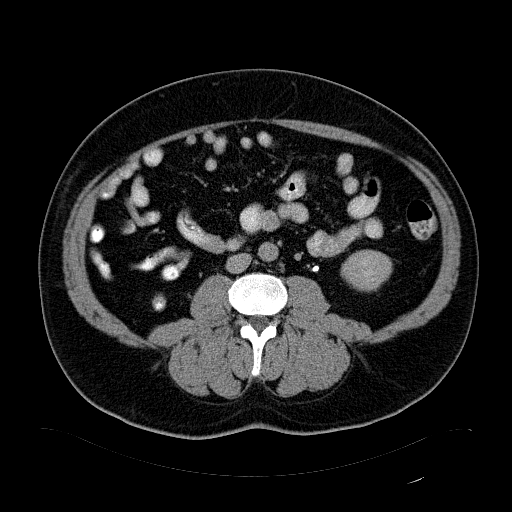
Picture 1: Delayed-phase CT, axial slice, soft-tissue window.
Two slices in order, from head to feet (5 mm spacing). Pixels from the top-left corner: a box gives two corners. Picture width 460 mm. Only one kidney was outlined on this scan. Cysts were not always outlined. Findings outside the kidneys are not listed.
The picture shows the left kidney, 47 mm in long axis; box x1=341 y1=250 x2=391 y2=291.
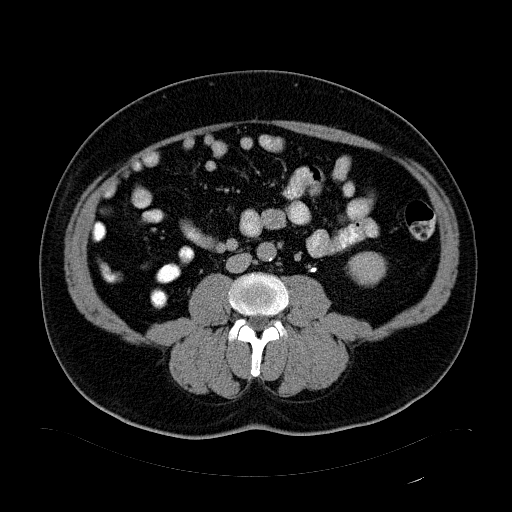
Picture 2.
Left kidney: 37 × 32 mm; box x1=347 y1=251 x2=386 y2=285.